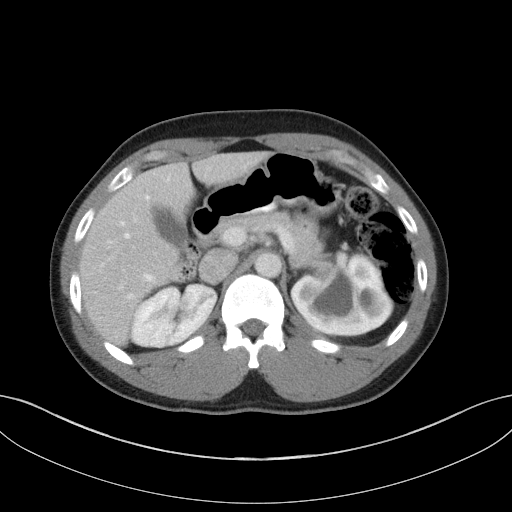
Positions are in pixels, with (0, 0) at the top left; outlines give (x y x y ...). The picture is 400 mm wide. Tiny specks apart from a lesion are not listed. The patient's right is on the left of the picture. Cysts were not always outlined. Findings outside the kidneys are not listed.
FINDINGS:
1. The right kidney is seen (7.7 × 4.4 cm); outline (199 283 211 287 216 292 217 299 204 323 181 343 167 347 143 347 133 343 131 330 134 313 140 302 157 291 168 286 175 286 182 292 186 285).
2. Edge of the mass in the left kidney (part 1 of 2): 3.6 × 1.6 cm; outline (324 261 334 264 339 273 346 277 348 282 349 298 343 289 338 289 334 287 336 282 335 273 324 278 320 278 315 274 316 269 320 262).
3. Edge of the mass in the left kidney (part 2 of 2): 1.5 × 1.1 cm; outline (367 289 372 293 372 301 370 305 364 307 360 304 359 297 361 290).
4. Left kidney: outline (354 253 365 254 378 267 383 288 393 302 393 310 384 323 372 330 354 336 329 335 314 328 301 315 291 298 291 289 295 281 300 276 307 274 314 274 320 279 324 279 335 273 334 285 325 293 321 301 325 304 330 300 336 303 343 300 348 304 350 300 349 282 345 276 339 273 337 267).
Venous-phase CT, axial slice, soft-tissue window.